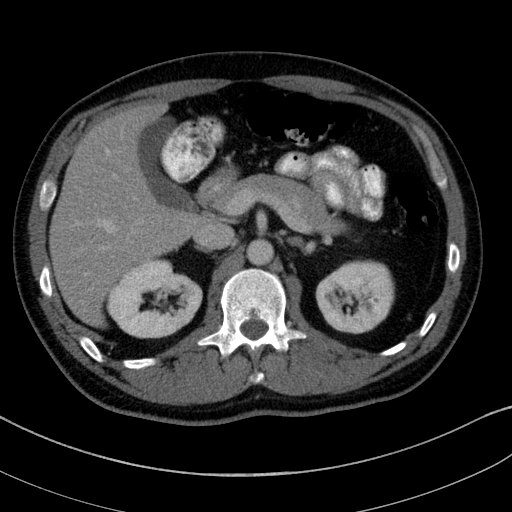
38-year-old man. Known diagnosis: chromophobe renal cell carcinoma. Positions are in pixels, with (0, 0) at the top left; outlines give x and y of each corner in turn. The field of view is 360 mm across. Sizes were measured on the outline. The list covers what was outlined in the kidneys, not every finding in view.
FINDINGS:
1. The right kidney is seen (68 × 55 mm); <outline>150 260 169 261 174 271 185 274 202 290 202 301 194 317 177 332 162 337 141 338 125 333 108 311 111 289 126 272</outline>.
2. The picture shows the left kidney, 58 mm in long axis; <outline>354 261 378 262 387 268 394 287 393 301 386 317 370 330 361 333 335 330 327 323 318 306 316 290 318 283 343 264</outline>.
Axial slice of a venous-phase CT, soft-tissue window, mean of 3 thin slices.